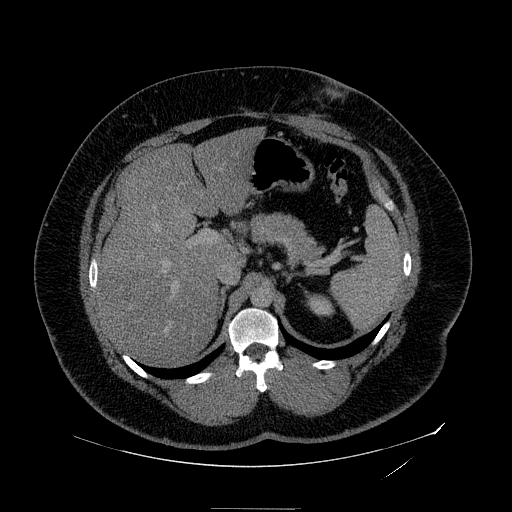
Picture 1: Axial slice of a contrast-enhanced CT, soft-tissue window (W 400, L 90).
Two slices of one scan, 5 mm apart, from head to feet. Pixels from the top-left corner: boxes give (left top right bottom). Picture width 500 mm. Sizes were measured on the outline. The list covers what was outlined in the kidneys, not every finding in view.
- Left kidney: 32 mm in long axis; box (306 293 335 316)
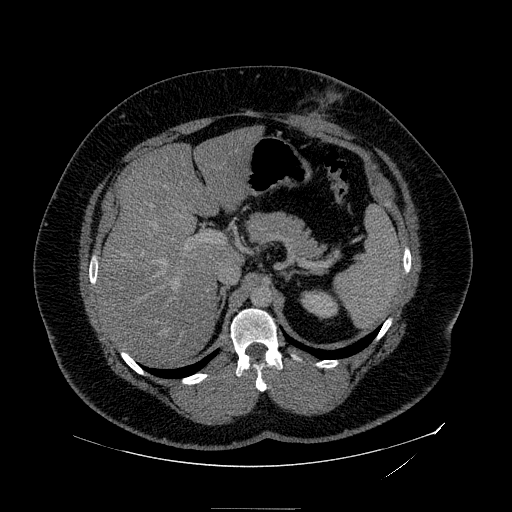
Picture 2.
- Left kidney: 42 × 27 mm; box (300 289 339 319)